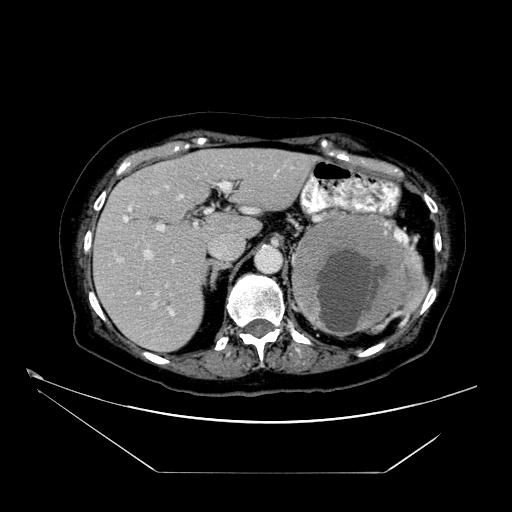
Picture 1: Contrast-enhanced CT, axial slice, soft-tissue window (W 300, L 70).
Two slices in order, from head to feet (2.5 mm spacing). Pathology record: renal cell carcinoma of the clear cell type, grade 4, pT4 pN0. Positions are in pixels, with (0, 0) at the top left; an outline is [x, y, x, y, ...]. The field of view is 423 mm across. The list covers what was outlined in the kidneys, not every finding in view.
FINDINGS: The picture shows the region outlined for the tumor in the left kidney, outline [331, 210, 377, 216, 400, 250, 408, 279, 408, 290, 404, 300, 397, 308, 389, 312, 370, 329, 358, 330, 341, 337, 317, 329, 299, 310, 293, 297, 291, 261, 301, 238, 308, 227, 319, 221, 322, 213].
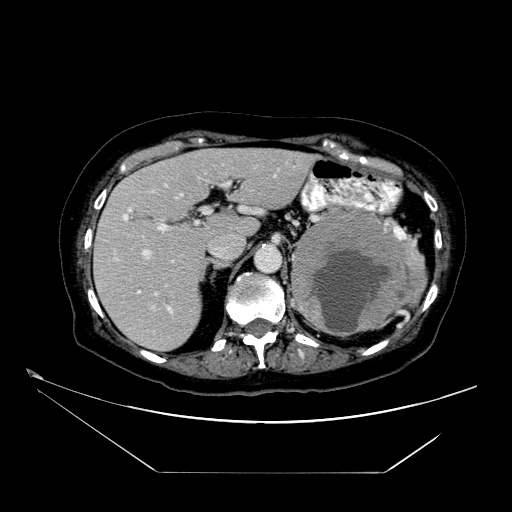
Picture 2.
FINDINGS: The region outlined for the tumor in the left kidney is seen; outline [333, 206, 347, 211, 369, 212, 379, 217, 405, 263, 409, 289, 405, 302, 379, 327, 342, 337, 314, 329, 296, 310, 291, 291, 292, 254, 304, 232, 318, 221, 322, 212].